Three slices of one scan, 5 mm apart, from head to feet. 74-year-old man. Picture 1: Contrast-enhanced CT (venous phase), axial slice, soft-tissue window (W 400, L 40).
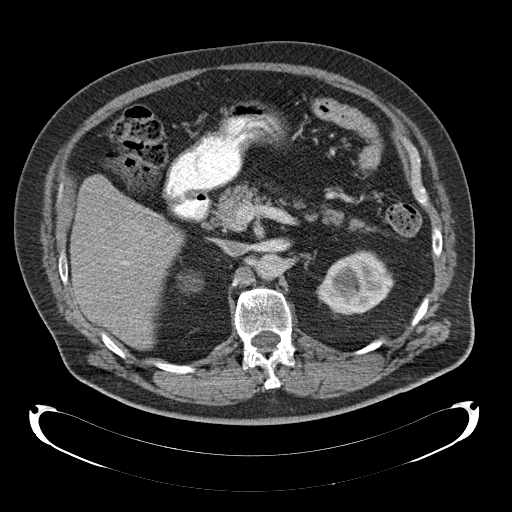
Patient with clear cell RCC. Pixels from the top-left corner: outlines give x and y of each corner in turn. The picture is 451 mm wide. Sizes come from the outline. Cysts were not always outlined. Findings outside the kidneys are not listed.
- Cyst in the upper pole of the right kidney: 23 × 18 mm, averaging 0 HU; <outline>189 271 198 273 199 277 203 280 202 288 196 291 187 291 182 289 181 287 182 281 179 276 181 274 189 273</outline>
- Left kidney: 69 mm in long axis, mean 115 HU; <outline>359 250 373 253 392 275 392 287 386 297 365 312 344 314 332 312 319 300 317 293 328 269 335 261</outline>
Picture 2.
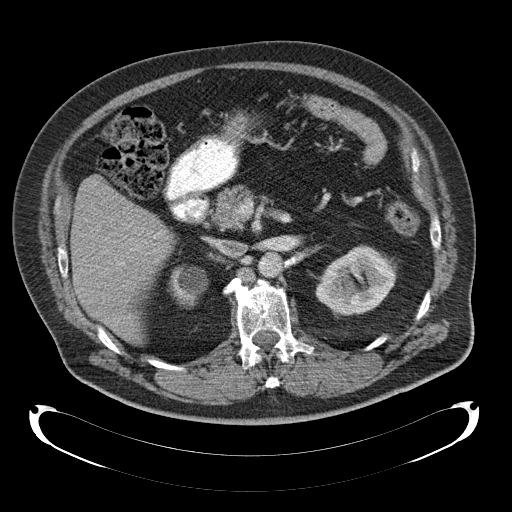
- Outer part of the right renal cyst: 15 mm in long axis; <outline>139 302 143 303 144 306 142 318 140 318 139 315 134 311 135 304</outline>
- Right kidney: averaging 65 HU; <outline>175 267 182 267 176 279 181 289 187 294 197 296 197 302 193 306 181 305 170 291 170 275</outline>
- Cyst in the upper pole of the right kidney: 28 mm in long axis, about 5 HU; <outline>188 267 197 267 203 270 207 278 207 284 206 288 203 292 197 295 187 293 186 291 181 289 177 279 179 273 183 268</outline>
- Left kidney: 75 × 57 mm; <outline>368 246 392 260 396 269 392 288 378 306 366 312 344 315 333 312 318 300 315 293 319 278 330 262 355 247</outline>
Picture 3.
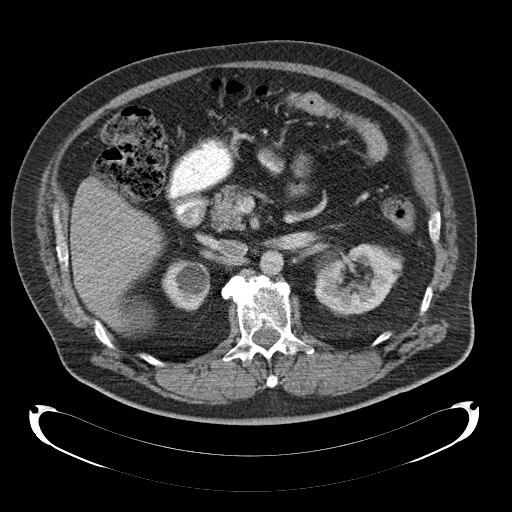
- Edge of the right renal cyst: 39 × 32 mm; <outline>124 295 130 299 133 296 140 296 141 300 146 301 154 311 155 324 151 329 147 330 146 332 131 335 124 331 119 303</outline>
- Right kidney: about 110 HU; <outline>182 260 200 263 209 273 209 277 197 263 193 262 182 267 175 276 174 282 178 289 189 295 197 296 205 289 209 283 207 295 195 310 188 311 174 306 164 292 161 283 167 267 174 261</outline>
- Cyst in the upper pole of the right kidney: 31 × 28 mm, averaging 5 HU; <outline>193 263 197 263 202 267 209 278 209 282 205 289 197 295 182 292 178 289 175 281 176 273 183 267</outline>
- Edge of the left renal cyst: 26 mm in long axis; <outline>324 250 329 250 336 252 339 259 336 261 333 268 331 271 318 273 315 272 315 264 319 259 320 256 323 254</outline>
- Left kidney: 85 × 57 mm; <outline>359 244 377 244 403 257 401 272 381 304 368 311 342 315 323 305 315 295 317 274 331 271 342 254 347 254</outline>